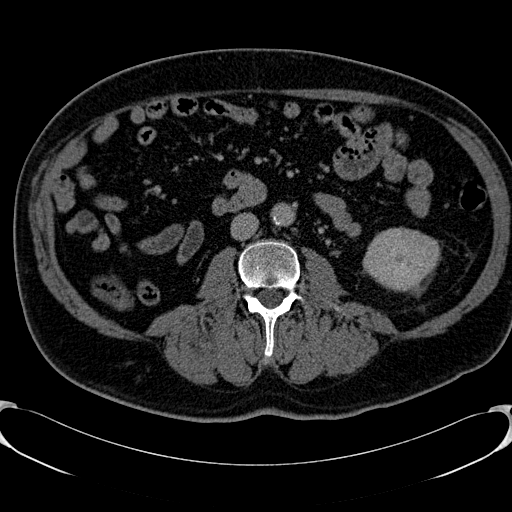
Picture 1: Axial slice of a contrast-enhanced CT (venous phase), soft-tissue window (W 450, L 110).
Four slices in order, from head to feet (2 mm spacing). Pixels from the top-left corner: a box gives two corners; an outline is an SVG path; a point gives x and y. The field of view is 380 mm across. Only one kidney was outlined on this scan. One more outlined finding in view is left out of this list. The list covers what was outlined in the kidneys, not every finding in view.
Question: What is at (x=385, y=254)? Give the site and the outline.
Answer: Left kidney, 60 × 49 mm, about 115 HU; outline M404 227L418 230L437 239L440 247V259L434 271L420 284L411 286L409 291L388 289L363 270L362 262L368 245L376 233L388 228Z.
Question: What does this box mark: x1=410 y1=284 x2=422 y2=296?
Answer: Left renal mass, 10 mm in long axis, about 40 HU.
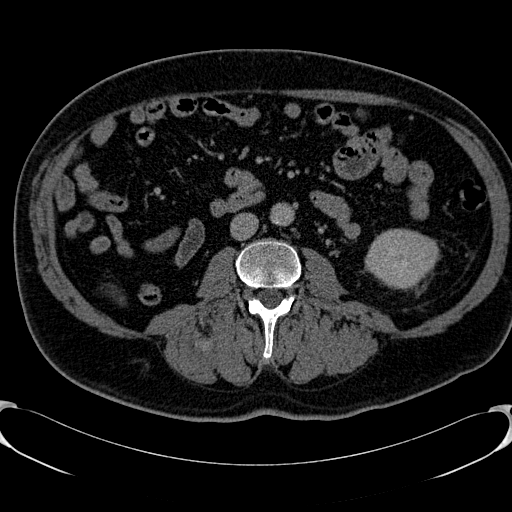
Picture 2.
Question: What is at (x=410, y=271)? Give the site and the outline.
Answer: Left kidney, 57 mm in long axis, about 115 HU; outline M405 228L435 240L439 250L438 260L433 270L412 288L389 287L365 269L369 248L375 236L383 231Z.
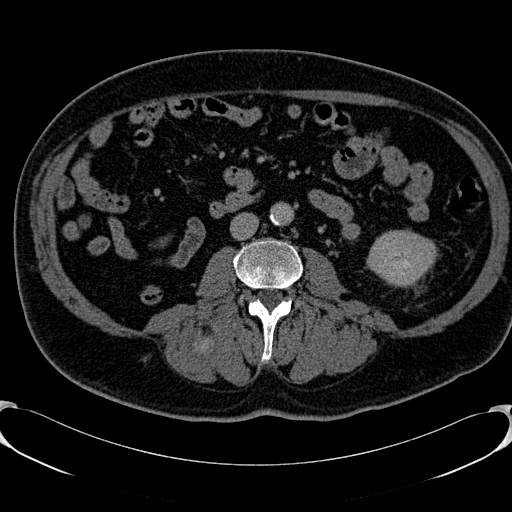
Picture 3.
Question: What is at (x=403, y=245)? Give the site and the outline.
Answer: Left kidney, 54 × 43 mm, about 110 HU; outline M408 229L433 240L437 257L432 267L412 285H391L367 266L370 249L376 237L387 231Z.
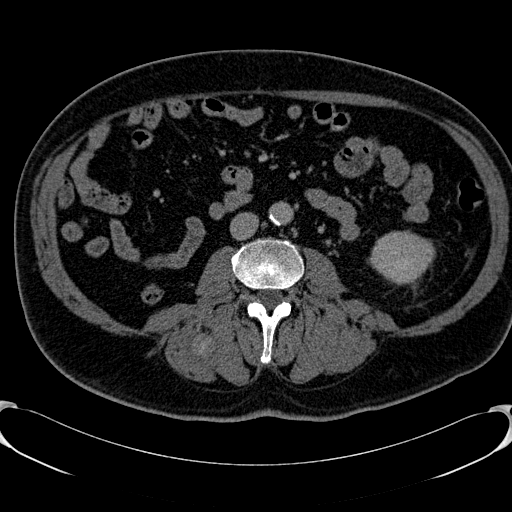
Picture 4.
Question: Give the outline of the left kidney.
Answer: Outline M409 230L429 239L435 248L432 264L410 284L399 285L388 281L368 263L376 240L390 231Z, 52 × 41 mm, mean 110 HU.